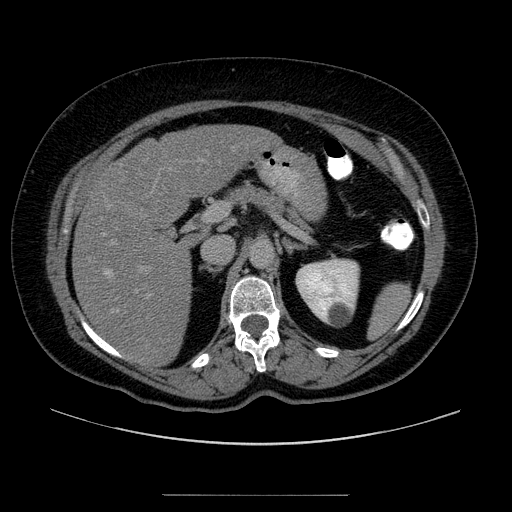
Axial slice of a delayed-phase CT, soft-tissue window (W 400, L 90).
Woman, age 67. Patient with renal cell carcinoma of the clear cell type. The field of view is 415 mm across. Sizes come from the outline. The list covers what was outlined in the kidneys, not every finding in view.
The picture shows the left kidney, 58 × 55 mm. Left renal cyst: 22 × 21 mm.